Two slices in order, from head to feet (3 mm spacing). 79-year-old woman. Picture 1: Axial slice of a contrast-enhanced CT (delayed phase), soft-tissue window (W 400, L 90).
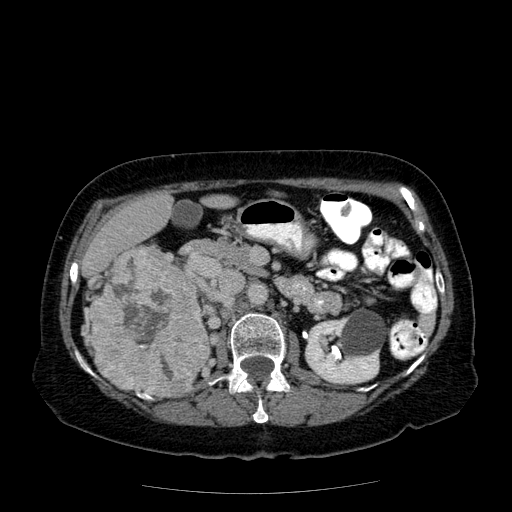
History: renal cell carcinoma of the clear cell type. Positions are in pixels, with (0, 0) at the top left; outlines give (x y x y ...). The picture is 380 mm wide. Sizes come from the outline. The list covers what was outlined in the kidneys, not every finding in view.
The picture shows a right renal mass, 11.7 × 8.7 cm; outline (156 245 162 251 171 254 175 262 196 281 197 299 210 353 197 373 191 392 182 397 160 399 142 390 119 389 101 375 94 362 89 306 102 291 115 259 138 246). The picture shows the left kidney, outline (347 317 339 337 340 347 345 354 353 357 369 356 379 350 379 367 375 377 348 384 330 382 316 374 305 358 309 331 315 324). A cyst in the left kidney is seen (3.8 cm in long axis); outline (359 309 377 313 383 321 386 332 380 349 369 355 352 356 343 351 340 337 348 317).
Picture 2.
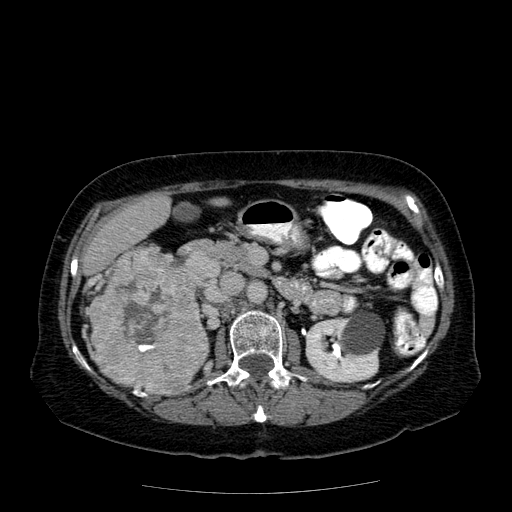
A right renal mass is seen (11.6 cm in long axis); outline (156 245 162 253 171 255 175 262 191 275 196 284 195 296 200 321 207 337 208 352 191 382 189 391 183 395 159 396 150 394 137 385 119 385 102 374 96 363 96 351 91 341 92 327 87 312 88 306 93 297 102 292 115 260 138 246). Left kidney: 6.0 × 4.6 cm; outline (348 318 339 341 344 351 363 356 378 349 376 373 369 378 351 382 333 381 323 377 309 363 305 353 308 330 323 320). Cyst in the left kidney: 3.7 × 3.1 cm; outline (360 310 374 313 380 318 384 328 383 338 379 347 370 353 363 355 355 355 347 353 344 351 340 341 342 331 350 316).